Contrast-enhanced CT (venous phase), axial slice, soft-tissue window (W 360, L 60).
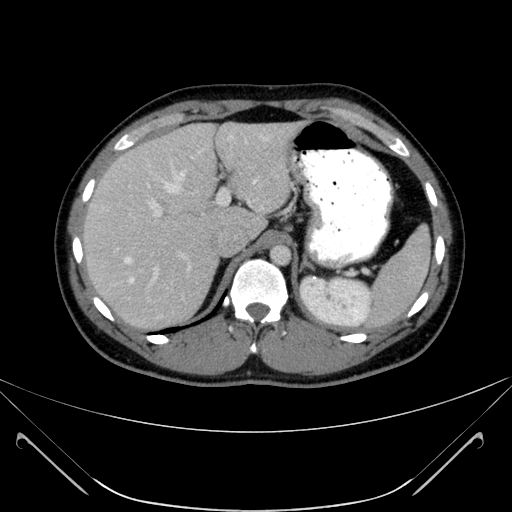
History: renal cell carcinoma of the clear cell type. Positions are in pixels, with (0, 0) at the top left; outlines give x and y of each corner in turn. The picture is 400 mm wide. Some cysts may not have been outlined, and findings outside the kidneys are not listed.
FINDINGS: The left kidney is seen (60 × 42 mm, averaging 160 HU); <outline>309 275 341 276 364 281 371 295 371 307 366 320 356 326 342 326 316 320 301 301 301 279</outline>.